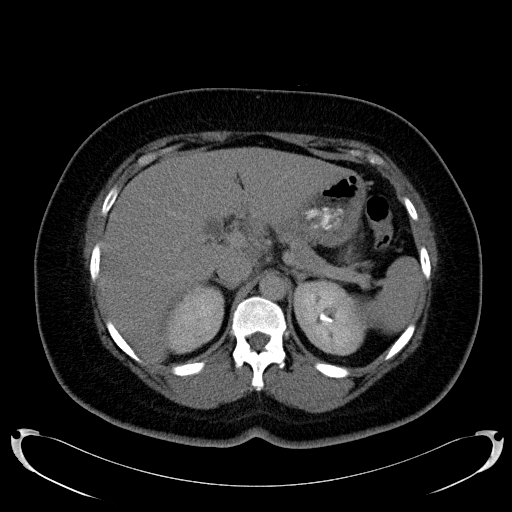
Picture 1: Contrast-enhanced CT, axial slice, soft-tissue window (W 400, L 90).
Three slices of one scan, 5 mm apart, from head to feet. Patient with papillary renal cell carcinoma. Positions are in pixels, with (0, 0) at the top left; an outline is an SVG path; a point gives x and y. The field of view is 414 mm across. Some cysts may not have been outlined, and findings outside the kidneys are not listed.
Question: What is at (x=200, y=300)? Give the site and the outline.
Answer: Right kidney, 64 × 41 mm, averaging 115 HU; outline M199 285H209L219 288L223 297V317L215 336L192 351L184 353L171 352L167 345L166 325L174 305L188 291Z.
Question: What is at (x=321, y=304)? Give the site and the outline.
Answer: Left kidney, 72 mm in long axis, about 125 HU; outline M326 279L338 283L351 294L353 311L360 326L365 329L364 339L356 351L346 355L327 353L307 339L293 308V295L298 284Z.
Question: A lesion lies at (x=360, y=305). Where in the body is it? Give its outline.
Answer: Edge of the left renal mass, 30 × 16 mm; outline M352 295L362 296L369 300L368 305L370 309L371 325L366 328L360 325L357 315L353 311Z.
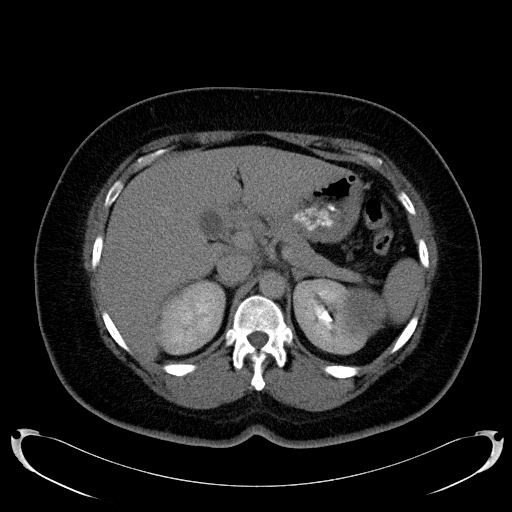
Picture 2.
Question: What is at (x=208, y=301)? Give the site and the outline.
Answer: Right kidney, 71 × 49 mm, mean 125 HU; outline M201 279L220 284L223 288L225 302L221 324L213 338L197 350L177 355L163 351L156 337L163 302L179 289Z.
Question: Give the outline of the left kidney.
Answer: Outline M327 278L347 287L338 310L344 334L366 339L361 349L348 354L332 353L316 348L306 338L293 308L292 294L298 282Z, 74 × 52 mm, averaging 130 HU.
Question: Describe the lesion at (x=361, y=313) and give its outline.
Answer: Left renal mass, 44 × 39 mm, about 50 HU; outline M348 288H369L377 293L384 302L386 317L383 326L367 338L348 336L343 332L339 311Z.
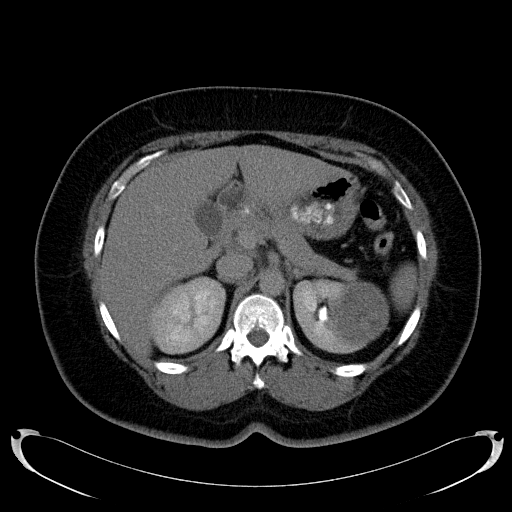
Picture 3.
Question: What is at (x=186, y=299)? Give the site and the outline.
Answer: Right kidney, 74 × 53 mm, about 125 HU; outline M197 276H208L221 282L225 292L223 313L211 339L197 349L184 353L171 354L160 351L151 337L148 319L153 305L167 288Z.
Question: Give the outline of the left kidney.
Answer: Outline M324 277L347 282L329 303V329L343 344L362 348L338 353L314 346L305 337L295 315L292 295L297 282Z, averaging 125 HU.
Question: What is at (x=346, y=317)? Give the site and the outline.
Answer: Left renal mass, 55 mm in long axis, averaging 45 HU; outline M356 280L369 282L378 287L389 305L387 327L377 338L362 347L344 344L336 338L329 325L331 301L339 294L345 284Z.